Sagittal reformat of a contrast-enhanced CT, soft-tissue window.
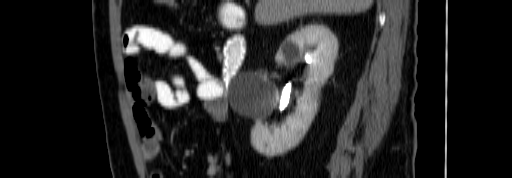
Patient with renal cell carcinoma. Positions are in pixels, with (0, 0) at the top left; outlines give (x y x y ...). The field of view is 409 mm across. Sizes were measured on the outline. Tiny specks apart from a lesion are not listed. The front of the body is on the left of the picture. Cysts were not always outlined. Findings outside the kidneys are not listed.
| Finding | Details | Position |
|---|---|---|
| Right renal cyst (no. 1) | 42 mm in long axis | outline (262 69 276 87 274 108 262 118 241 115 230 104 227 98 227 87 231 79 239 72 254 72) |
| Right kidney (part 1 of 3) | 12 × 6 mm | outline (274 72 280 76 270 79 266 76 266 73) |
| Right kidney (part 2 of 3) | – | outline (283 41 281 44 281 51 284 59 285 67 283 68 278 68 275 67 276 64 274 61 274 56 276 50) |
| Right kidney (part 3 of 3) | – | outline (321 22 337 37 338 58 327 83 321 88 316 114 300 142 282 155 272 155 269 158 256 152 251 143 254 119 266 116 269 122 275 119 278 121 291 111 291 106 282 111 275 108 277 88 283 86 293 78 300 77 306 65 300 61 299 46 285 37 300 25) |
| Right renal cyst (no. 2) | 23 × 15 mm | outline (284 41 293 41 299 47 299 61 291 68 286 67 282 52 282 44) |